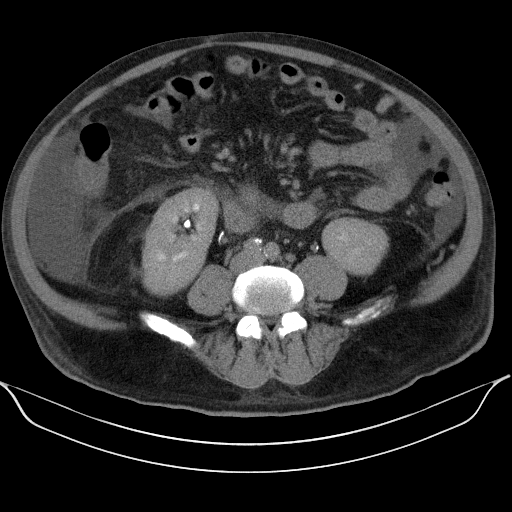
Picture 1: Axial slice of a delayed-phase CT, soft-tissue window.
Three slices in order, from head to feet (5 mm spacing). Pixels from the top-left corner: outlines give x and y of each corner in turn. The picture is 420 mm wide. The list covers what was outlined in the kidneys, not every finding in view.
[{"finding": "right kidney", "details": "9.9 × 5.8 cm", "outline": "<outline>191 187 208 189 218 200 219 210 204 266 195 280 178 293 163 298 147 293 141 281 142 237 145 226 166 198</outline>"}, {"finding": "left kidney", "details": "5.8 × 4.8 cm", "outline": "<outline>356 217 376 223 385 229 389 238 389 250 376 271 367 276 352 275 326 256 321 234 331 219</outline>"}]
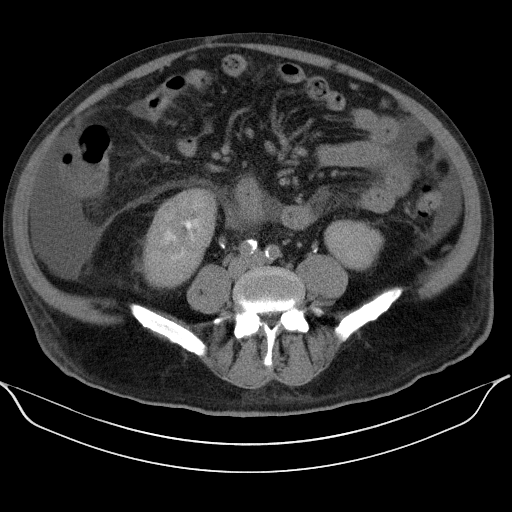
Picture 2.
[{"finding": "right kidney", "details": "9.3 × 5.2 cm", "outline": "<outline>196 187 206 189 215 198 217 216 213 236 197 270 186 282 173 289 160 290 151 287 144 279 141 257 144 235 155 210 166 198 183 190</outline>"}, {"finding": "left kidney", "details": "5.0 × 4.2 cm", "outline": "<outline>336 219 361 220 379 230 384 238 383 246 370 268 363 271 348 269 327 250 324 233 332 221</outline>"}]
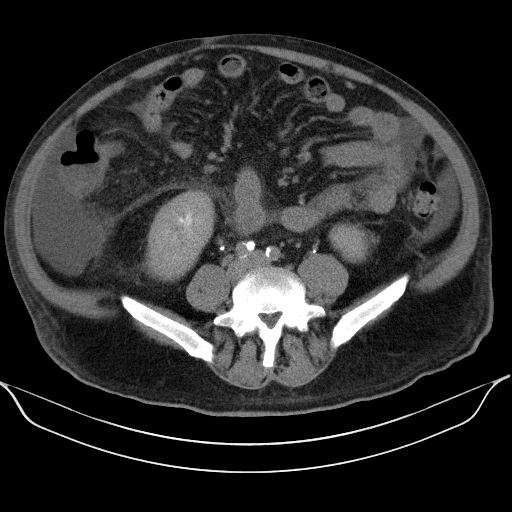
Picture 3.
[{"finding": "right kidney", "details": "8.3 × 5.0 cm", "outline": "<outline>199 190 205 192 213 202 215 218 212 234 197 262 185 276 175 282 158 281 150 277 144 262 146 235 155 212 166 201 182 192</outline>"}, {"finding": "left kidney", "details": "4.2 × 3.3 cm", "outline": "<outline>348 222 361 225 378 238 378 241 365 261 357 263 344 261 332 248 327 236 328 230 335 223</outline>"}]